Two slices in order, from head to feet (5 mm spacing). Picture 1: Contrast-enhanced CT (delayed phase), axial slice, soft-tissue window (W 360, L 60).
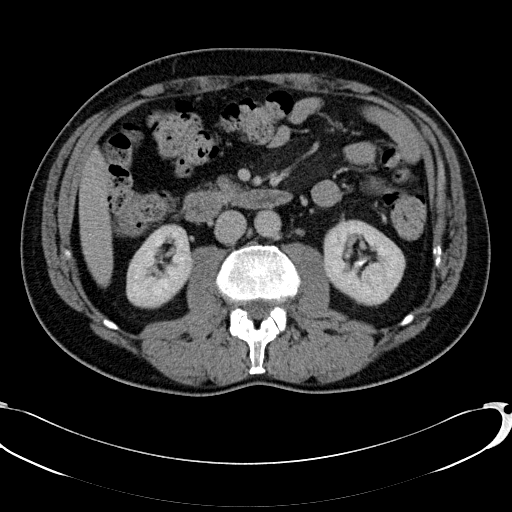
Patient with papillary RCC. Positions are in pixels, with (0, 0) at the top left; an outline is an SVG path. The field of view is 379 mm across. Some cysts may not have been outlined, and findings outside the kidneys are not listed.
FINDINGS:
1. The right kidney is seen (68 × 43 mm, averaging 120 HU); outline M166 224L178 225L187 235L193 261L186 281L171 300L159 307L143 308L134 305L126 293L127 271L131 259L157 228Z.
2. Left kidney: 69 × 58 mm; outline M354 219L371 225L394 241L403 254L405 264L401 279L389 298L380 304L365 305L334 288L326 276L323 239L326 231L340 220Z.
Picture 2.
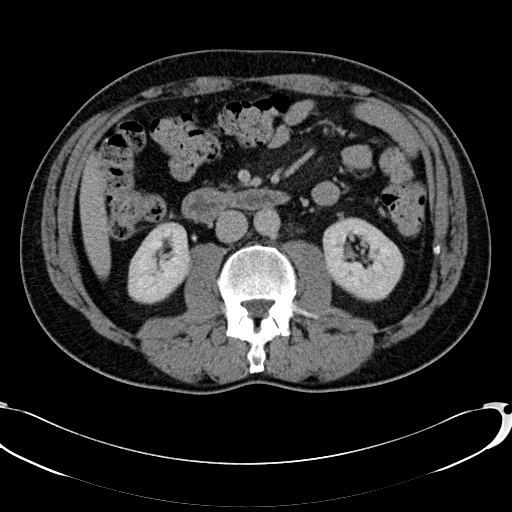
FINDINGS:
1. Right kidney: 66 × 42 mm, mean 125 HU; outline M175 222L183 226L186 234L189 256L187 274L163 300L150 304L135 301L128 291L131 259L156 225Z.
2. The left kidney is seen (68 × 54 mm); outline M338 219H363L397 246L403 258V269L386 298L375 301L359 299L332 280L326 266L322 237L325 228Z.